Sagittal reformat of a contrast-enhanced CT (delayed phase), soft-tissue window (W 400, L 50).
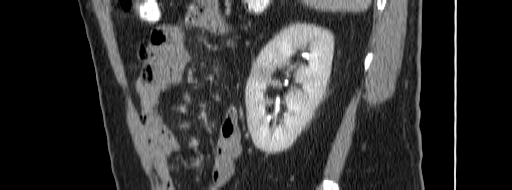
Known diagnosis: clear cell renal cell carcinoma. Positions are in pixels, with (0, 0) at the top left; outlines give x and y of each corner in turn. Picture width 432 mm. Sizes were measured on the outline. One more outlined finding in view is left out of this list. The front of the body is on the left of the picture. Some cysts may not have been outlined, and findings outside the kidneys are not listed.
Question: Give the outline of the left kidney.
Answer: <outline>298 21 325 27 334 37 326 94 314 118 291 147 278 153 265 153 253 144 245 115 244 89 252 62 261 48 287 24</outline>, 118 × 68 mm.